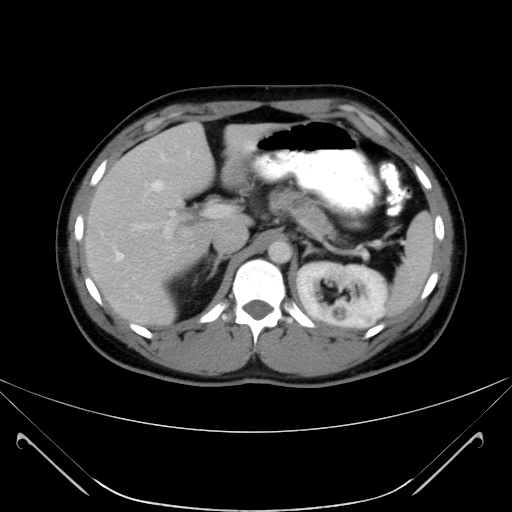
Picture 1: Contrast-enhanced CT (venous phase), axial slice, soft-tissue window (W 360, L 60).
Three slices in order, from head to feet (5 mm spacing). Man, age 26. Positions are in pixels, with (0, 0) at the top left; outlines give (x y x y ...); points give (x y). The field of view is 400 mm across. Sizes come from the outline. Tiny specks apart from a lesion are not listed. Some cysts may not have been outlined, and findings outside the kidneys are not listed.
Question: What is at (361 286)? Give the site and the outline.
Answer: Left kidney, 76 × 54 mm; outline (323 260 344 265 366 265 382 274 387 282 385 314 365 328 340 326 313 319 301 305 296 280 299 269 308 262).
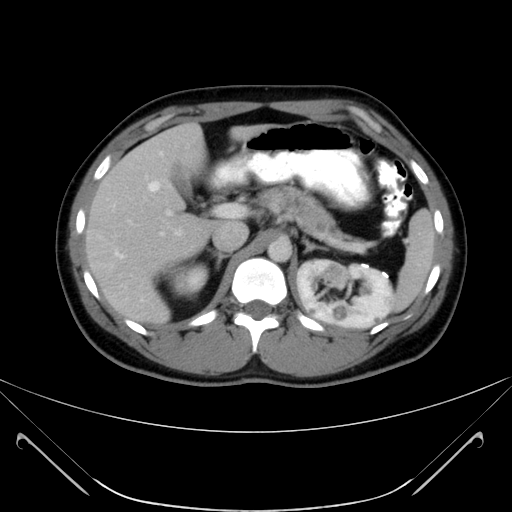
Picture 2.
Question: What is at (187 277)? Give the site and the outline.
Answer: Right kidney, 35 mm in long axis; outline (195 262 204 263 208 270 208 277 203 288 192 299 174 296 171 291 169 280 177 268).
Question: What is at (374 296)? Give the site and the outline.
Answer: Left kidney, 80 × 53 mm; outline (314 258 330 259 346 265 352 263 368 264 388 276 394 294 392 310 387 317 364 329 324 323 306 314 302 307 297 286 298 270 303 261).
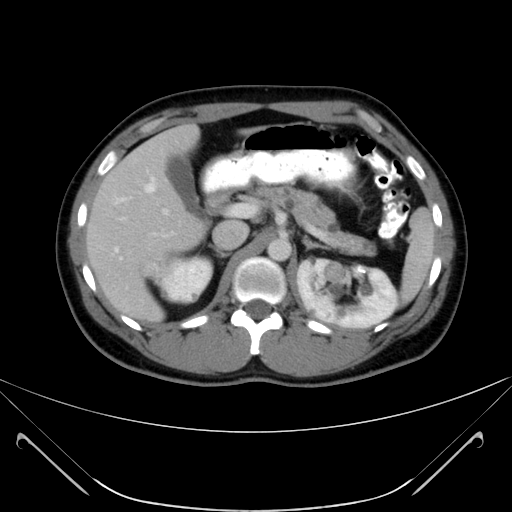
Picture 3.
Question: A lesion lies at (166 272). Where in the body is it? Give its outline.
Answer: Right renal mass, 28 × 21 mm; outline (173 254 172 273 165 281 157 283 143 275 143 268 147 260 158 256).
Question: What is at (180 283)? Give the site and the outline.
Answer: Right kidney, 49 mm in long axis; outline (200 254 211 259 212 275 198 299 182 304 160 297 154 282 162 283 172 274 174 258).
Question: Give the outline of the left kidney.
Answer: Outline (317 258 332 260 324 267 324 276 335 294 342 292 342 283 348 274 345 266 357 263 378 268 389 276 396 289 396 310 390 317 368 328 325 323 307 313 302 303 297 283 300 263 305 259 313 266), 84 mm in long axis.
The right renal mass proved to be clear cell RCC.